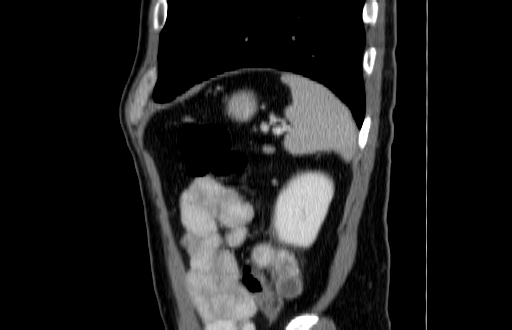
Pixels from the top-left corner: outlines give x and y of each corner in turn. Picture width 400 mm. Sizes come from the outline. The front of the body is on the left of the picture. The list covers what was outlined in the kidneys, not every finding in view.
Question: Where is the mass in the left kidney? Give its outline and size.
Answer: <outline>270 243 294 253 299 263 299 277 302 283 301 291 296 297 289 300 276 293 269 272 252 265 251 253 255 244</outline>, 53 × 26 mm.
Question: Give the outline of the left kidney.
Answer: <outline>307 170 326 173 333 180 334 190 318 236 307 249 296 246 283 249 274 239 272 225 276 196 288 180</outline>, 69 × 43 mm.
Tissue diagnosis of the mass in the left kidney: clear cell renal cell carcinoma.
Contrast-enhanced CT, sagittal reformat, soft-tissue window (W 400, L 90).